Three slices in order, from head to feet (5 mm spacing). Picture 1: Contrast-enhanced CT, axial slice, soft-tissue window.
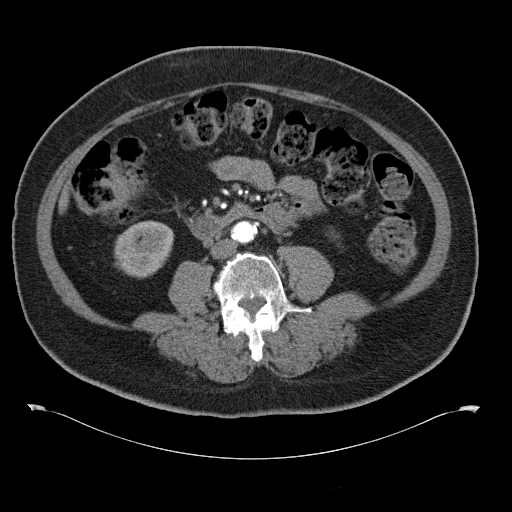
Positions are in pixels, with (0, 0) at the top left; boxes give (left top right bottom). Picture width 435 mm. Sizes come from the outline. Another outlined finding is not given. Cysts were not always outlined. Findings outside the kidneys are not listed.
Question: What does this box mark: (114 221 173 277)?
Answer: Right kidney, 5.6 cm in long axis.
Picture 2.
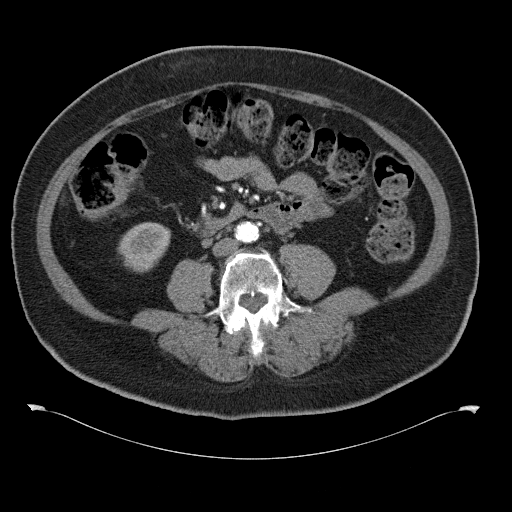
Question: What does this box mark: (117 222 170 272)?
Answer: Right kidney, 4.9 cm in long axis.
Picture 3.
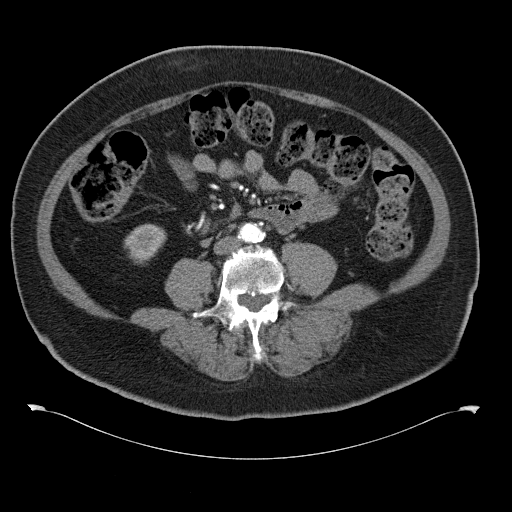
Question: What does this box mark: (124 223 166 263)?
Answer: Right kidney, 3.8 × 2.9 cm.